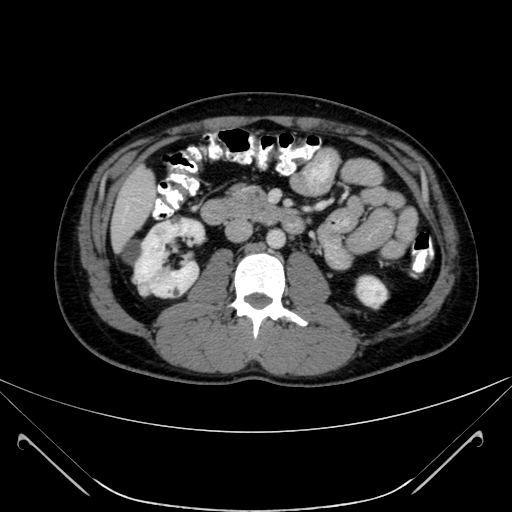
Picture 1: Axial slice of a contrast-enhanced CT (venous phase), soft-tissue window (W 360, L 60).
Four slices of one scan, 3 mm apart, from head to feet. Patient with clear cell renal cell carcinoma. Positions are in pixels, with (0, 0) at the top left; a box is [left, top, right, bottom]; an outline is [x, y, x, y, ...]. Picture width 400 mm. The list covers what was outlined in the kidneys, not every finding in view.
- Right kidney: 72 × 55 mm; outline [181, 216, 195, 219, 204, 226, 204, 243, 189, 247, 180, 238, 176, 240, 180, 251, 194, 252, 199, 267, 199, 275, 180, 297, 164, 299, 151, 294, 153, 288, 148, 281, 136, 285, 133, 283, 133, 265, 142, 254, 141, 240, 157, 223, 174, 217, 178, 221]
- Left kidney: 30 × 24 mm, about 160 HU; outline [358, 276, 374, 276, 384, 283, 388, 291, 388, 297, 379, 308, 375, 309, 368, 306, 356, 297, 354, 290]
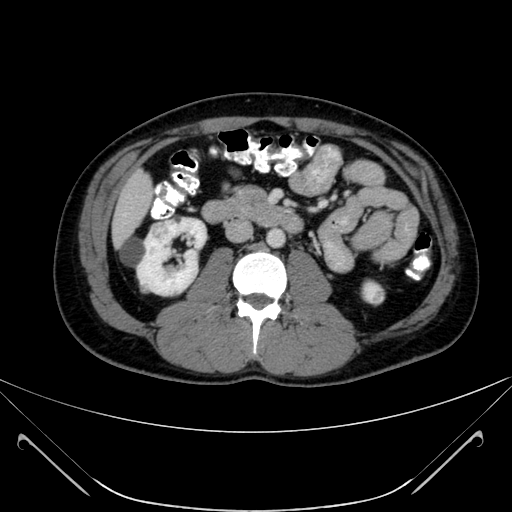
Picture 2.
- Right kidney: 71 mm in long axis; outline [181, 216, 200, 219, 206, 228, 207, 238, 199, 252, 198, 274, 188, 288, 177, 296, 164, 297, 150, 292, 146, 283, 139, 285, 134, 268, 146, 251, 143, 240, 149, 230, 154, 238, 162, 241, 170, 232, 166, 223, 161, 221, 174, 217, 179, 222]
- Left kidney: 22 mm in long axis, mean 135 HU; outline [368, 279, 379, 283, 384, 291, 384, 298, 378, 304, 375, 305, 367, 302, 361, 296, 362, 285]
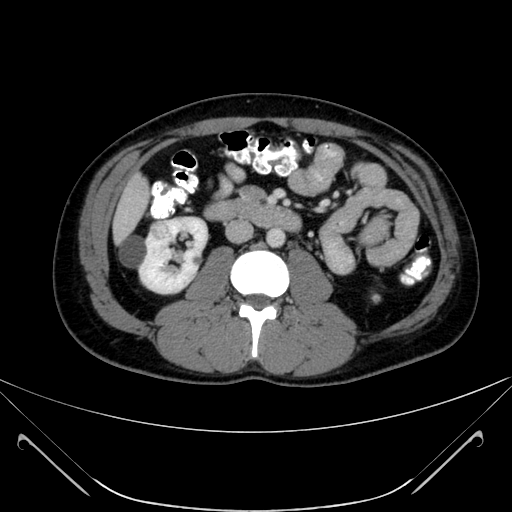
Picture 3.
- Right kidney: 70 mm in long axis; outline [179, 216, 199, 217, 204, 220, 208, 237, 202, 255, 196, 254, 191, 258, 194, 264, 199, 265, 196, 275, 184, 289, 173, 294, 162, 295, 145, 288, 139, 280, 136, 269, 143, 262, 148, 251, 144, 238, 148, 232, 157, 241, 164, 241, 168, 237, 170, 230, 163, 220]
- Left kidney: 7 mm in long axis; box [372, 294, 380, 302]
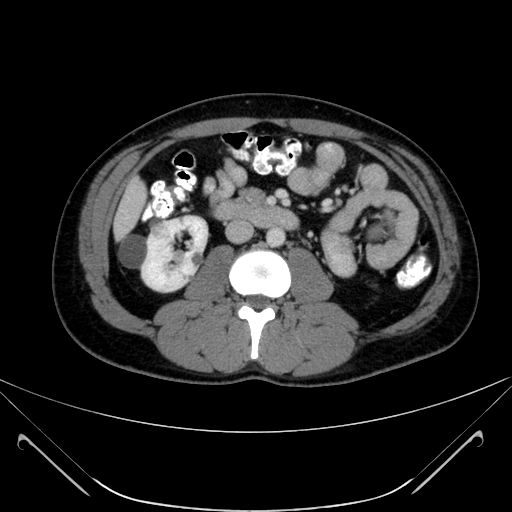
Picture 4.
- Right kidney: 70 mm in long axis; outline [185, 214, 202, 217, 207, 225, 208, 235, 203, 253, 194, 251, 190, 257, 194, 265, 199, 266, 194, 275, 180, 289, 173, 292, 161, 293, 148, 287, 142, 280, 138, 268, 147, 256, 146, 238, 150, 232, 157, 239, 163, 240, 169, 234, 163, 220]